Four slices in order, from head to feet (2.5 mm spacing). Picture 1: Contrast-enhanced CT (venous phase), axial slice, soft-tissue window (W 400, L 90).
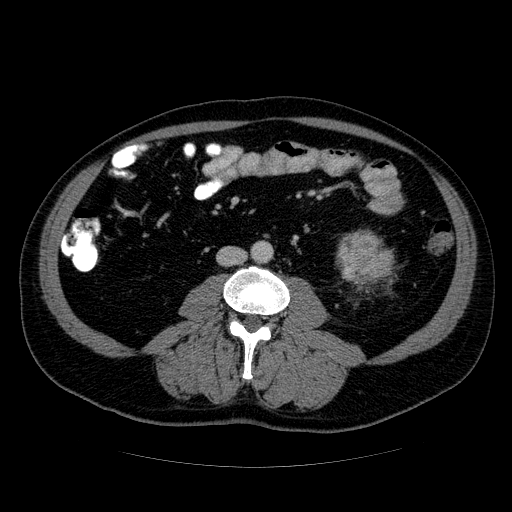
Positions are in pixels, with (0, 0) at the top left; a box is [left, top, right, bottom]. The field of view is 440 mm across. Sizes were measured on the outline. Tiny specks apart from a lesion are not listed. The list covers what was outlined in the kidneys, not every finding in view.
Mass in the left kidney: 65 × 46 mm, mean 80 HU; box [335, 230, 398, 293].
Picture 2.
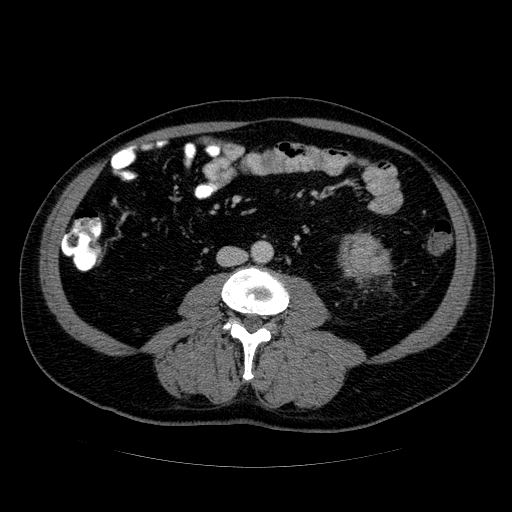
The picture shows the edge of the mass in the left kidney, 52 mm in long axis; box [337, 230, 392, 286].
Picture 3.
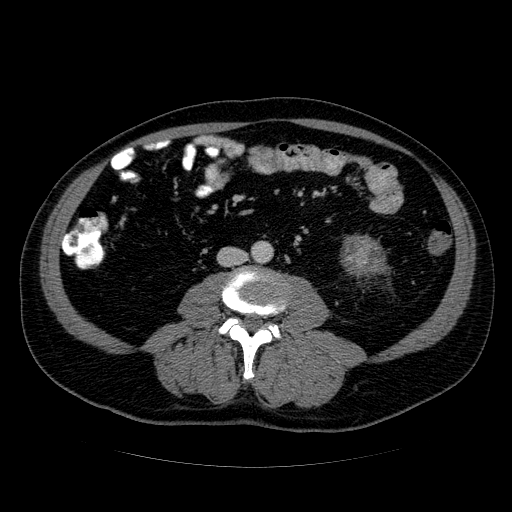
The edge of the mass in the left kidney is seen (49 × 38 mm); box [340, 233, 389, 279].
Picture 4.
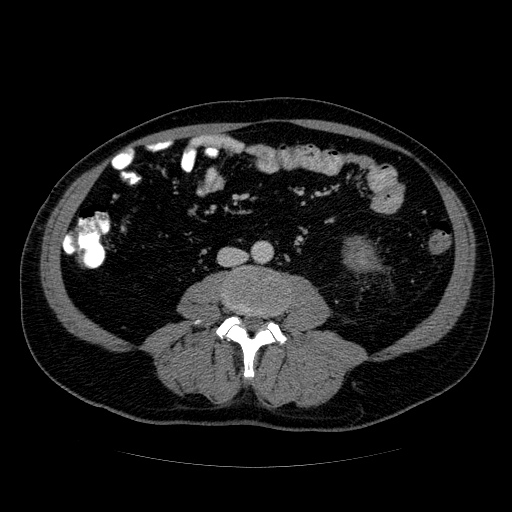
Outer part of the mass in the left kidney: 43 × 30 mm; box [342, 236, 383, 272].
The mass in the left kidney proved to be clear cell renal cell carcinoma.